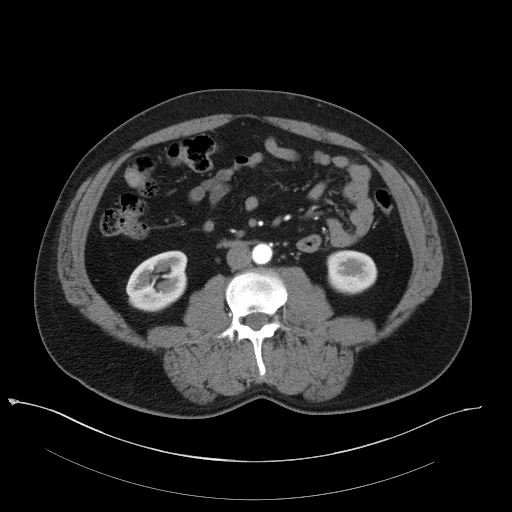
Picture 1: Contrast-enhanced CT (arterial phase), axial slice, soft-tissue window (W 400, L 50).
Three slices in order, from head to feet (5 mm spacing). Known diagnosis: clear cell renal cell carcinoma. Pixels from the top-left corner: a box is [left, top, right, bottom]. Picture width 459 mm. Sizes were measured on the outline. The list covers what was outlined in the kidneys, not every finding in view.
- Right kidney: 67 × 46 mm; box [126, 250, 186, 311]
- Left kidney: 49 × 41 mm; box [326, 250, 376, 294]
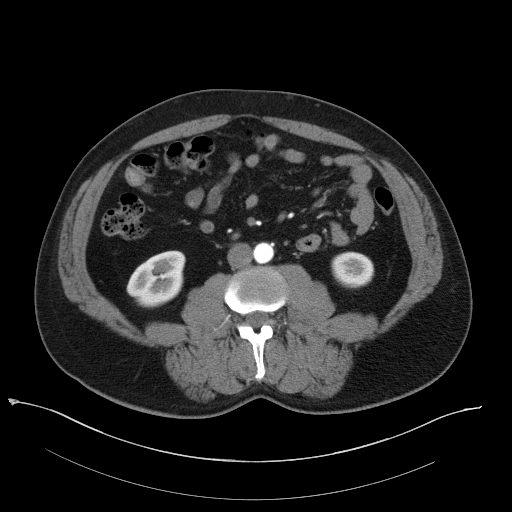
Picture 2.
- Right kidney: 62 mm in long axis; box [126, 250, 185, 307]
- Left kidney: 41 mm in long axis; box [331, 252, 373, 288]
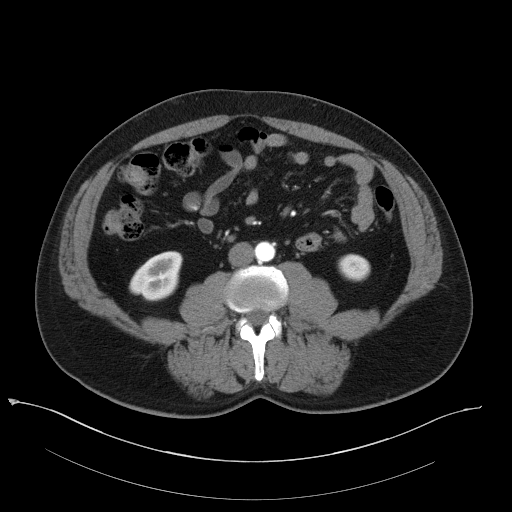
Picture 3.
- Right kidney: 57 × 39 mm; box [128, 251, 182, 301]
- Left kidney: 32 mm in long axis; box [337, 254, 370, 281]